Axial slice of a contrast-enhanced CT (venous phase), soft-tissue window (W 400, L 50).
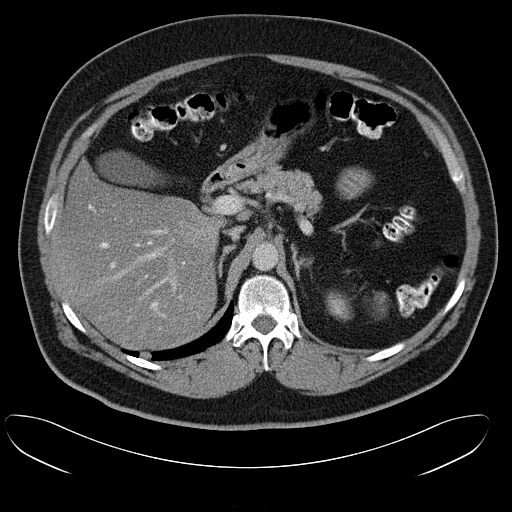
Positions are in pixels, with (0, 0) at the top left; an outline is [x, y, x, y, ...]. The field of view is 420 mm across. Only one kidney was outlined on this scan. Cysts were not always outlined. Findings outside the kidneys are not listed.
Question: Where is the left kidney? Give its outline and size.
Answer: Outline [327, 294, 340, 294, 346, 299, 349, 308, 349, 318, 343, 319, 329, 313, 326, 301], 26 × 17 mm, about 60 HU.